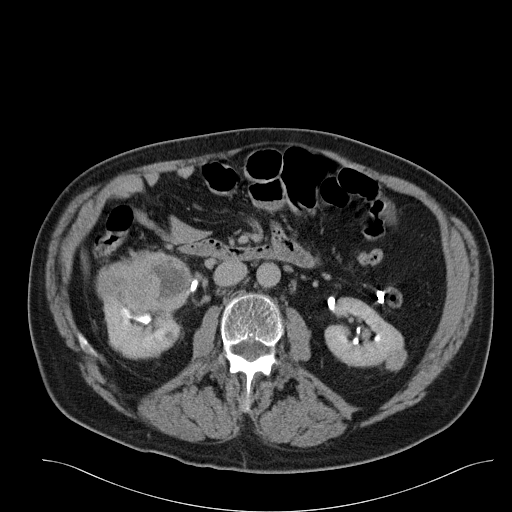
Picture 1: Axial slice of a delayed-phase CT, soft-tissue window.
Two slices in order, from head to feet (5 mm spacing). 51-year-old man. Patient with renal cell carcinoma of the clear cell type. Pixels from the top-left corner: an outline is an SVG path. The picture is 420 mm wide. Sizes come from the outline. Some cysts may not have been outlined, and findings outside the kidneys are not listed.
| Finding | Details | Position |
|---|---|---|
| Right kidney | 6.8 × 3.9 cm | outline M103 303L120 305L135 315L166 317L173 314L180 326V333L172 346L157 357H125L109 344Z |
| Mass in the right kidney | 8.0 × 5.4 cm | outline M137 251H162L186 263L191 275L189 294L186 303L170 315L136 314L120 305L102 302L95 286L98 272L102 266L128 257Z |
| Left kidney | 6.7 cm in long axis | outline M351 297L371 306L399 331L403 338V347L387 349L383 361L374 366H349L340 361L326 345V327L341 323L348 326L350 339L356 335L358 323L356 319L350 323L346 317L336 318L338 299Z |
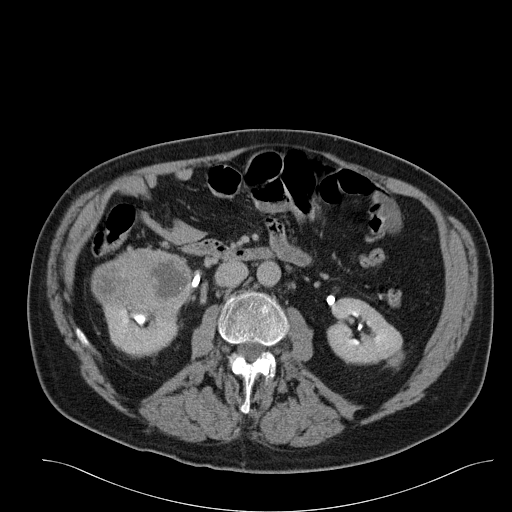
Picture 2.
| Finding | Details | Position |
|---|---|---|
| Right kidney | 6.6 × 3.7 cm | outline M102 306L126 309L159 319L173 320L176 317V335L168 346L154 355L130 356L113 345Z |
| Mass in the right kidney | 8.4 cm in long axis | outline M148 248L166 251L186 261L191 271V293L173 319L103 306L91 291V277L95 268L124 251Z |
| Left kidney | 6.6 × 5.0 cm | outline M346 297L355 298L374 308L399 331L402 339L401 348L390 351L385 359L373 364L347 363L337 356L326 335L327 327L336 322L332 309L336 301Z |